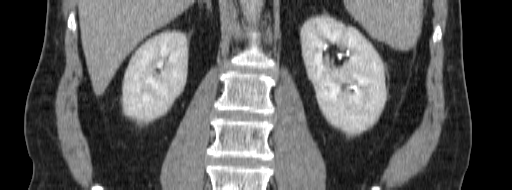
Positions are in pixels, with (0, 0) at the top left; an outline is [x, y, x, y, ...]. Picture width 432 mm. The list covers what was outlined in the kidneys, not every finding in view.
FINDINGS:
1. The picture shows the right kidney, 87 × 52 mm, mean 145 HU; outline [163, 30, 178, 30, 186, 33, 188, 43, 187, 75, 180, 94, 165, 114, 145, 124, 139, 124, 127, 117, 121, 102, 124, 71, 134, 51, 151, 36].
2. Left kidney: 109 mm in long axis, averaging 145 HU; outline [324, 13, 355, 27, 371, 42, 385, 63, 387, 99, 378, 121, 357, 136, 346, 135, 326, 121, 308, 79, 301, 55, 300, 28, 313, 15].
Contrast-enhanced CT (delayed phase), coronal reformat, soft-tissue window (W 400, L 50).